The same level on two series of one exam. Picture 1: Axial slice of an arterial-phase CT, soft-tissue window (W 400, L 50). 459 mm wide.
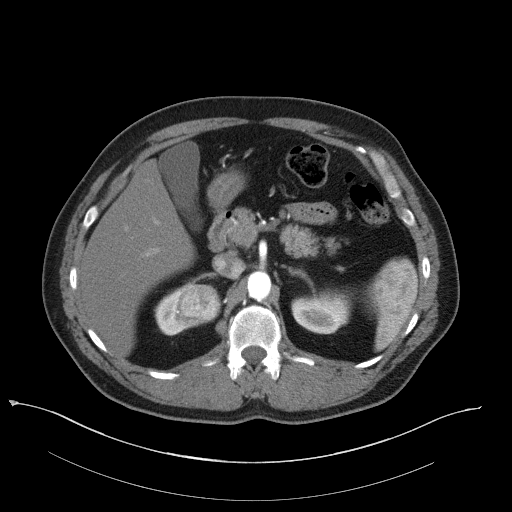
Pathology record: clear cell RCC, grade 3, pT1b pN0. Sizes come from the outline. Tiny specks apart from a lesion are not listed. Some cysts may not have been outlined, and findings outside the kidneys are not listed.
| Finding | Details |
|---|---|
| Right kidney | about 130 HU |
| Tumor in the upper pole of the right kidney | 45 mm in long axis, mean 110 HU |
| Left kidney | 55 × 37 mm, averaging 110 HU |
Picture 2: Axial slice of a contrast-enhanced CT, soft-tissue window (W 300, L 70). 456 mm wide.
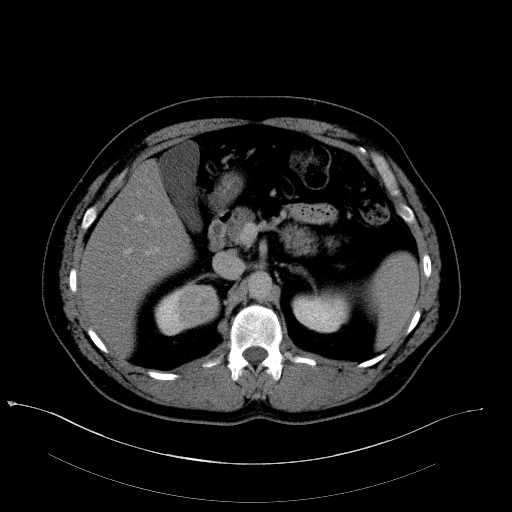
| Finding | Details |
|---|---|
| Right kidney | averaging 110 HU |
| Tumor in the upper pole of the right kidney | 44 × 39 mm, about 80 HU |
| Left kidney | 54 × 37 mm |
Mean attenuation of the tumor in the upper pole of the right kidney: 110 HU on picture 1 (arterial phase) and 80 HU on picture 2.